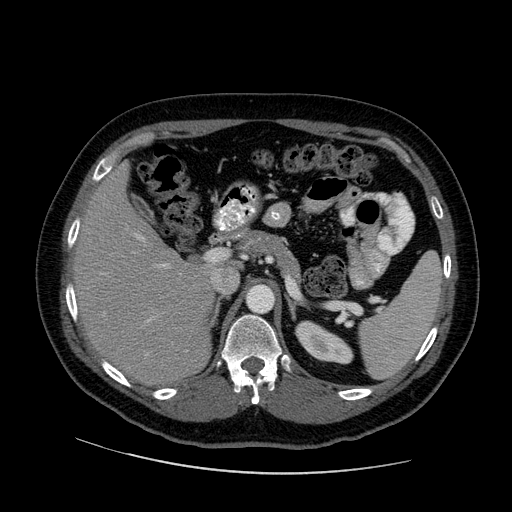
Contrast-enhanced CT, axial slice, soft-tissue window (W 450, L 110).
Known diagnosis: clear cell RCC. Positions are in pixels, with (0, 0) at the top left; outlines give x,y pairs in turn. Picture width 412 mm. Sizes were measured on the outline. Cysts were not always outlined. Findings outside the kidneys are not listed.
The picture shows the left kidney, 5.3 × 2.5 cm, about 170 HU; outline (309,321,339,336,349,346,352,353,348,363,337,363,312,356,295,335,296,325).